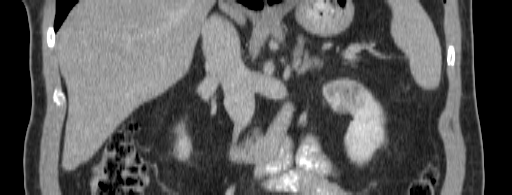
Contrast-enhanced CT, coronal reformat, soft-tissue window.
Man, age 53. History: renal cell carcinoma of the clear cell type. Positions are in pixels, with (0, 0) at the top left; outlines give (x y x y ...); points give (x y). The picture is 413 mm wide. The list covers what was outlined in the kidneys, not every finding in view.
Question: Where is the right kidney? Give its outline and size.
Answer: Outline (180 121 185 125 191 140 191 154 187 160 178 160 172 153 175 137 172 130 173 126), 3.2 × 1.6 cm.
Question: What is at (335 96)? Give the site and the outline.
Answer: Left renal mass, 3.9 × 3.1 cm; outline (339 77 348 77 366 87 370 93 369 101 362 110 356 113 336 113 325 101 322 91 324 84).
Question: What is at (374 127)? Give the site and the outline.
Answer: Left kidney, 6.0 × 3.4 cm; outline (371 94 385 112 387 140 376 152 372 160 363 166 358 166 351 163 346 154 344 137 352 120 351 115 365 107).